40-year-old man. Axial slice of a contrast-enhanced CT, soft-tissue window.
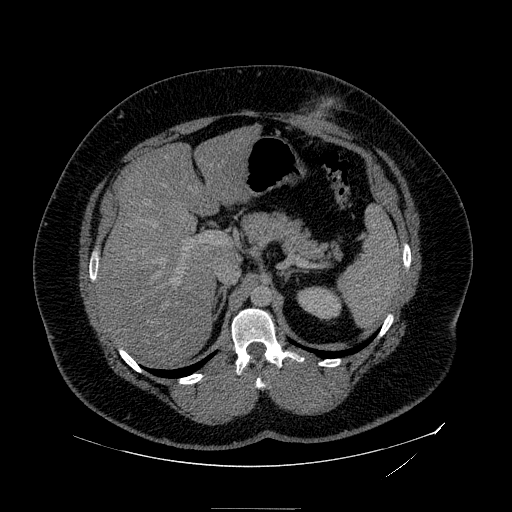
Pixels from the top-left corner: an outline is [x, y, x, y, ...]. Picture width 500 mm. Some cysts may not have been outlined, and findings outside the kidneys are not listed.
- Left kidney: 4.7 cm in long axis; outline [313, 286, 326, 287, 333, 290, 339, 296, 342, 303, 339, 316, 326, 320, 312, 315, 298, 304, 296, 297, 297, 291, 305, 287]